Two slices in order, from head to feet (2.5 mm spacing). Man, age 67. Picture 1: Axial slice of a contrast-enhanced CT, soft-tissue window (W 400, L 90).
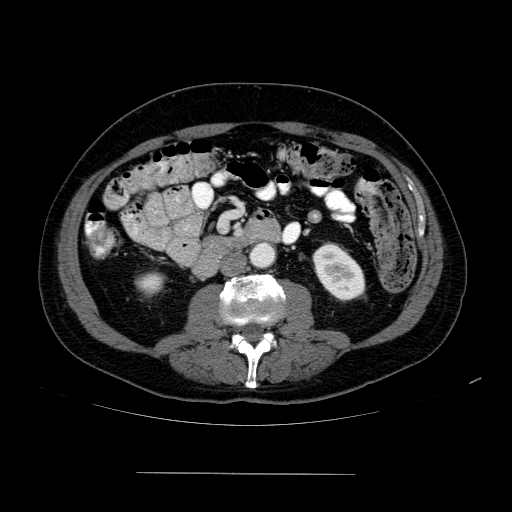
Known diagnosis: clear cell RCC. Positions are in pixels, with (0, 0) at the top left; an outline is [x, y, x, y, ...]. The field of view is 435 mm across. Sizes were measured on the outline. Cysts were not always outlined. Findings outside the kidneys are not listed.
| Finding | Details | Position |
|---|---|---|
| Right kidney | 25 × 20 mm | outline [148, 273, 158, 273, 162, 275, 163, 279, 162, 287, 159, 291, 151, 296, 148, 296, 137, 289, 135, 283, 137, 279] |
| Left kidney | 54 × 35 mm, averaging 195 HU | outline [321, 245, 336, 245, 357, 263, 361, 269, 365, 286, 360, 295, 344, 300, 334, 297, 325, 289, 316, 273, 313, 260, 313, 254] |
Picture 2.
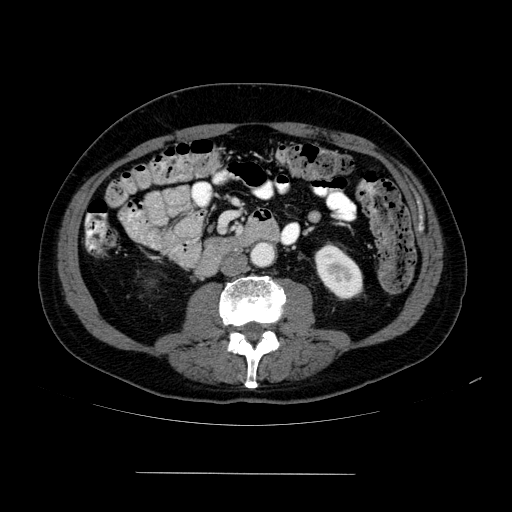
- Left kidney: 51 × 32 mm, about 200 HU; outline [334, 245, 357, 264, 362, 278, 362, 290, 357, 295, 349, 298, 338, 297, 321, 281, 314, 258, 315, 253, 322, 246]